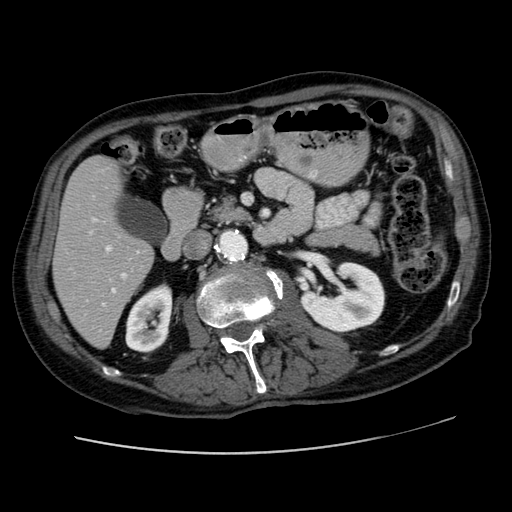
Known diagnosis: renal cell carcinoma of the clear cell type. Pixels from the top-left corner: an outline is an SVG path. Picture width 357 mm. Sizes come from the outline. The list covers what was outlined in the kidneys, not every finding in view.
Right kidney: 52 mm in long axis; outline M160 284L168 285L171 290L172 313L167 340L153 351L141 352L130 349L126 344V320L132 304L148 290Z. The picture shows the left kidney, 59 × 48 mm; outline M352 262L378 275L384 294L383 308L380 315L371 324L345 331L332 330L315 322L304 309L301 297L310 290L319 295L336 296L339 294V287L330 281L332 277H335L340 286L353 287L350 280L339 278L336 272L341 263Z.
Contrast-enhanced CT, axial slice, soft-tissue window.